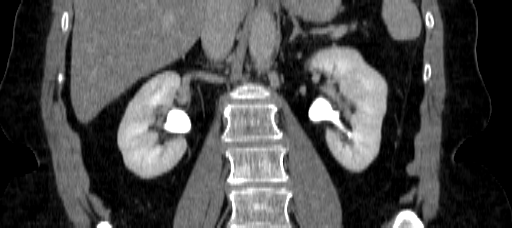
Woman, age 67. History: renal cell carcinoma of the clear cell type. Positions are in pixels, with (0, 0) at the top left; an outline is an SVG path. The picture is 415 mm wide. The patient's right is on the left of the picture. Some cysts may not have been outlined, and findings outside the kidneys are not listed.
- Right kidney: 9.1 × 5.8 cm; outline M162 71H175L188 80L191 89L187 112L191 124L184 134L187 147L179 162L169 171L153 178H142L123 162L117 144L118 126L128 102L146 80Z
- Left kidney: 10.6 cm in long axis; outline M327 46L353 47L367 63L384 77L387 84V107L381 124L378 153L372 162L360 172H351L344 168L331 153L325 137L322 105L317 99L320 93L319 87L326 78L322 74L316 82L306 66V61L314 52Z
Delayed-phase CT, coronal reformat, soft-tissue window (W 400, L 90).